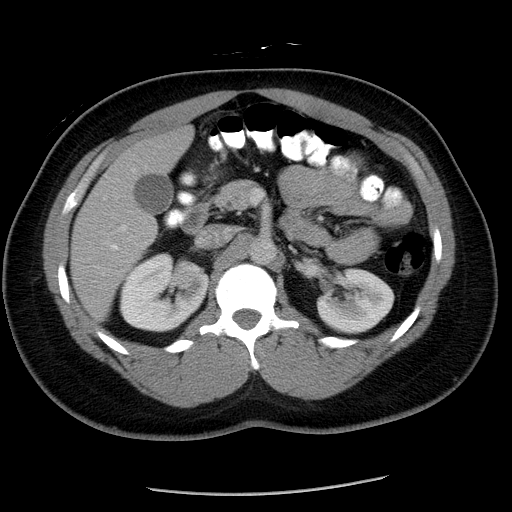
Picture 1: Venous-phase CT, axial slice, soft-tissue window (W 360, L 60).
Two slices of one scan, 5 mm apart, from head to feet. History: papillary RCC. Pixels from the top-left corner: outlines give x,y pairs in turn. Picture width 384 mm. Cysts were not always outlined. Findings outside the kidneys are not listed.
FINDINGS:
1. The picture shows the right kidney, 7.1 × 5.6 cm; outline (159,253,167,253,174,263,186,260,202,268,208,279,204,298,198,309,179,326,165,331,151,331,134,327,123,318,119,307,121,287,128,274,142,261).
2. Left kidney: 5.9 × 4.9 cm; outline (348,268,361,269,372,273,387,284,393,293,393,302,389,312,375,325,356,333,342,332,329,326,319,317,316,304,317,298,322,294,322,284,334,273).
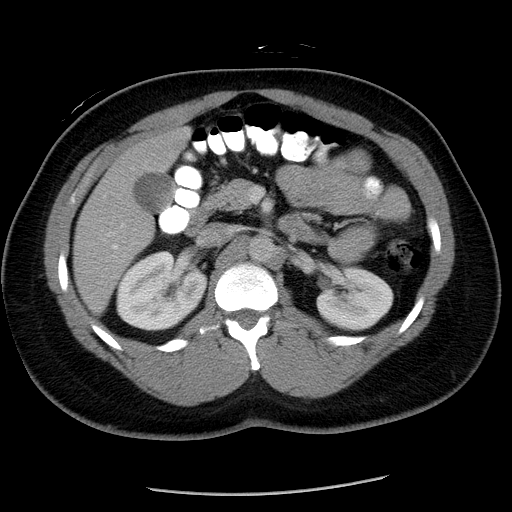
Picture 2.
FINDINGS:
1. The right kidney is seen (7.2 × 5.7 cm, about 130 HU); outline (167,251,176,258,197,267,205,274,204,293,197,307,172,327,147,330,123,321,117,312,118,286,128,269,138,260,153,253).
2. Left kidney: 5.9 × 4.8 cm; outline (358,267,382,279,393,295,387,312,374,324,360,330,343,329,326,321,318,311,316,299,322,283,333,269).